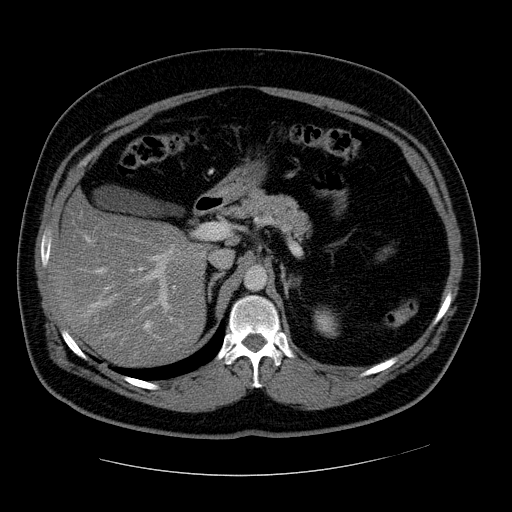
Picture 1: Axial slice of a contrast-enhanced CT, soft-tissue window (W 400, L 90).
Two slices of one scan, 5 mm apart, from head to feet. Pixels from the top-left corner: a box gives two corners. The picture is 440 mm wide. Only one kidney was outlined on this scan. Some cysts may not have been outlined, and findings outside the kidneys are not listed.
- Left kidney: 3.0 cm in long axis, about 65 HU; box x1=313 y1=307 x2=339 y2=337
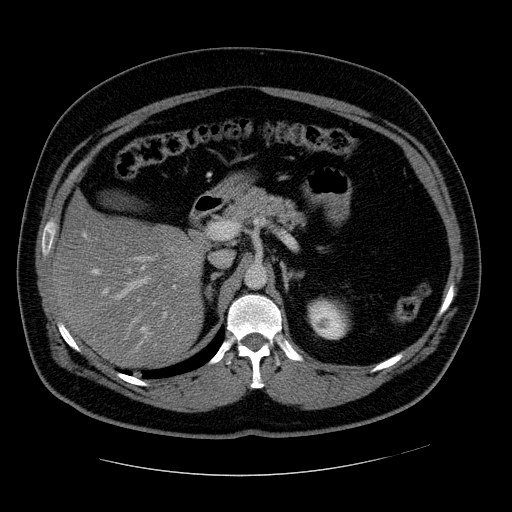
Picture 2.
| Finding | Details | Position |
|---|---|---|
| Left renal mass | 1.1 cm in long axis, mean 90 HU | box x1=317 y1=318 x2=328 y2=328 |
| Left kidney | 4.3 × 3.4 cm | box x1=306 y1=297 x2=351 y2=339 |